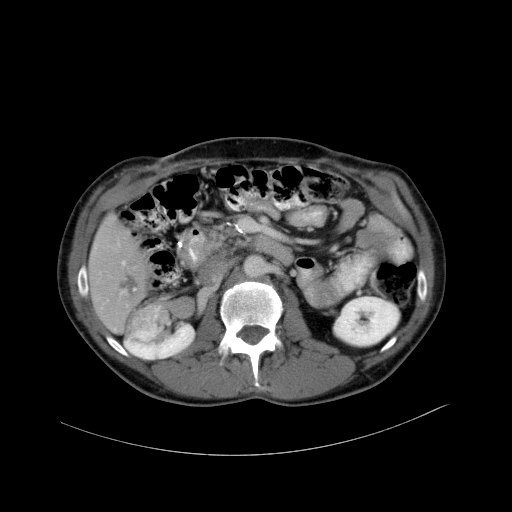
Picture 1: Axial slice of a contrast-enhanced CT (venous phase), soft-tissue window (W 400, L 90).
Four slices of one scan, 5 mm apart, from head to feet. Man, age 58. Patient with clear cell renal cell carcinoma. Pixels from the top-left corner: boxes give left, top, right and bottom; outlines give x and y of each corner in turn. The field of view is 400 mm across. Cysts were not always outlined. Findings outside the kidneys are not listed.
FINDINGS:
1. The picture shows the region outlined for the tumor in the lower pole of the right kidney, <outline>145 313 154 314 161 319 165 315 165 320 160 330 154 336 148 337 146 332 140 329 142 317</outline>.
2. The right kidney is seen (57 mm in long axis); <outline>151 303 168 303 172 310 192 325 195 333 192 343 165 358 145 359 134 355 124 343 133 312</outline>.
3. The picture shows the left kidney, 56 mm in long axis, averaging 215 HU; <outline>371 296 396 303 400 314 396 328 372 346 349 346 332 333 336 316 349 300</outline>.
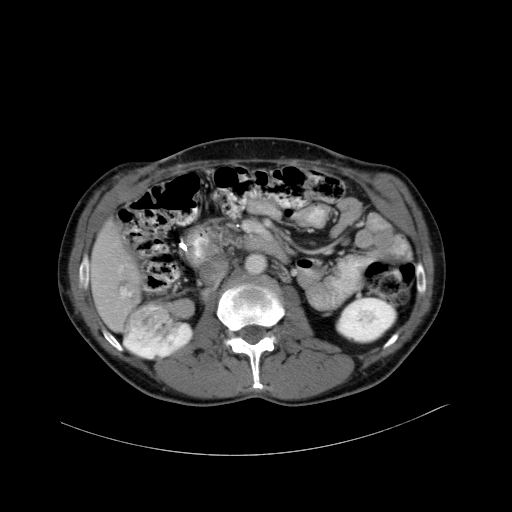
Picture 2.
FINDINGS:
1. The picture shows the region outlined for the tumor in the lower pole of the right kidney, <outline>143 312 147 313 152 313 156 314 161 319 164 316 165 317 165 320 161 321 163 325 163 329 160 334 150 335 142 331 140 325 144 314</outline>.
2. Right kidney: 55 × 43 mm; <outline>150 303 167 303 173 313 190 325 192 335 190 341 169 355 151 359 125 347 124 335 133 311</outline>.
3. Left kidney: 50 mm in long axis, about 225 HU; <outline>377 298 387 301 396 309 396 323 382 337 370 343 351 342 339 335 335 328 341 311 352 300</outline>.
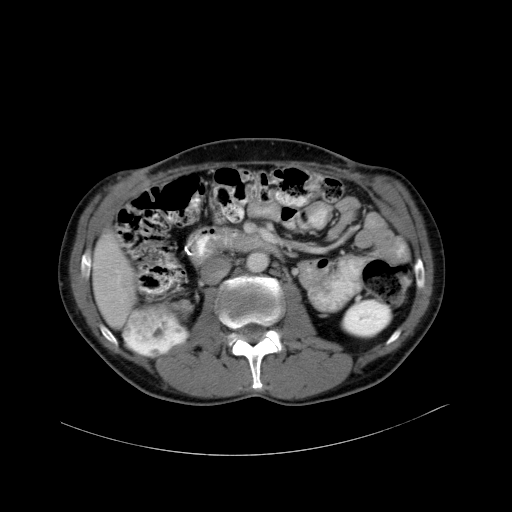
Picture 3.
FINDINGS:
1. The picture shows the region outlined for the tumor in the lower pole of the right kidney, <outline>142 315 151 315 159 317 163 328 162 337 155 338 150 333 141 329</outline>.
2. The picture shows the right kidney, <outline>161 303 170 305 188 332 184 342 158 354 157 349 152 350 152 356 128 347 123 336 133 311</outline>.
3. Left kidney: 42 × 31 mm, mean 220 HU; <outline>371 299 386 303 391 309 392 318 390 323 370 338 353 336 341 327 341 321 346 310 354 302</outline>.
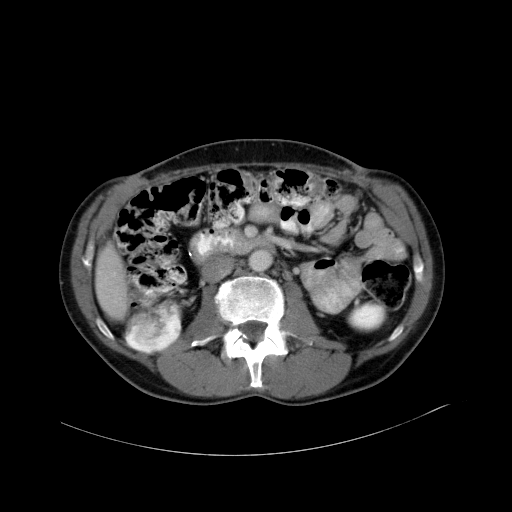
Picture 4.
FINDINGS:
1. The right kidney is seen (49 × 34 mm); <outline>165 301 177 304 180 309 180 334 176 341 167 347 151 352 136 349 128 345 125 336 133 315 147 312</outline>.
2. Outer part of the region outlined for the tumor in the lower pole of the right kidney: <box>150 322 157 333</box>.
3. The picture shows the left kidney, 31 × 24 mm; <outline>365 302 372 302 382 306 386 315 384 323 376 329 370 331 357 330 352 328 348 322 349 314 351 310</outline>.